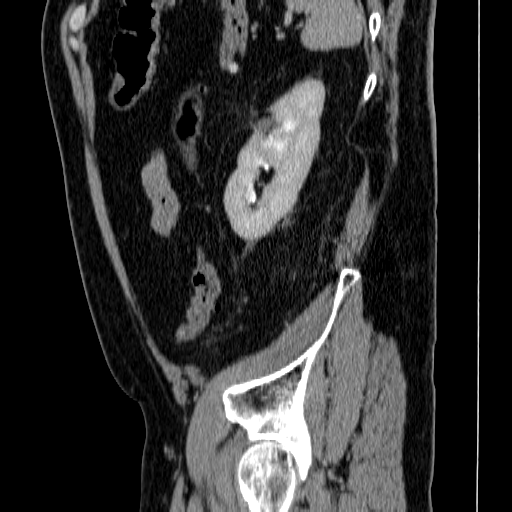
Sagittal reformat of a delayed-phase CT, soft-tissue window (W 350, L 50).
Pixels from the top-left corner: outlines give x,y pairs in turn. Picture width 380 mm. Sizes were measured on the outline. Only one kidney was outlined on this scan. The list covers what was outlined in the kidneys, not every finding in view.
- Left kidney: about 110 HU; outline (317,78,322,81,324,87,318,144,291,212,264,236,253,242,243,239,235,233,230,225,223,200,228,178,237,166,237,156,254,130,265,137,270,134,276,122,269,109,270,105,298,81)